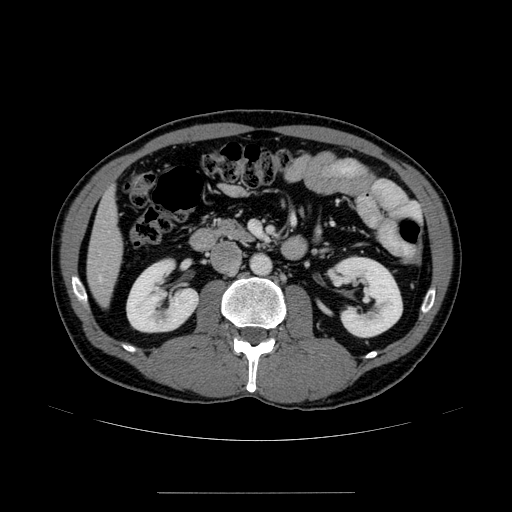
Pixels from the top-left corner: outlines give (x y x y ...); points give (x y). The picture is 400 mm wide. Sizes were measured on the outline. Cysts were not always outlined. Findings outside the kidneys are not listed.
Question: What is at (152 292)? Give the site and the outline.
Answer: Right kidney, 6.3 × 5.2 cm; outline (172 258 176 267 167 282 184 276 189 286 198 294 197 305 189 318 172 330 139 331 133 328 126 313 126 303 133 282 152 263).
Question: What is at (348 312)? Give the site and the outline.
Answer: Left kidney, 6.7 × 5.7 cm; outline (349 256 368 257 384 265 394 277 402 300 402 313 396 323 368 338 350 334 341 322 340 312 348 304 358 305 366 312 372 301 362 301 360 283 353 294 354 299 344 296 336 290 330 276 330 268).
Axial slice of a contrast-enhanced CT, soft-tissue window (W 400, L 90).